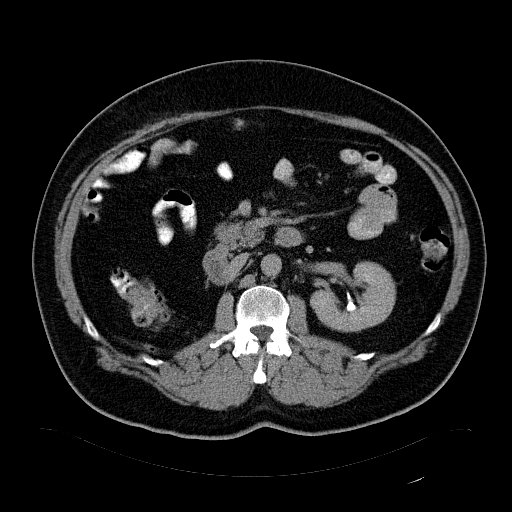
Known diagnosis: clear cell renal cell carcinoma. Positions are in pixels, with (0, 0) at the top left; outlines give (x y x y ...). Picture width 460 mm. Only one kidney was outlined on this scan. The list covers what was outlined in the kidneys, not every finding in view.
[{"finding": "left kidney", "details": "79 mm in long axis", "outline": "(373 262 388 271 394 282 395 300 390 313 376 325 356 331 332 329 318 320 311 307 311 294 327 284 340 302 341 310 347 305 347 291 357 305 354 292 360 295 363 288 357 286 353 289 346 283 342 285 336 281 344 275 351 275 358 263)"}]
Contrast-enhanced CT (delayed phase), axial slice, soft-tissue window (W 360, L 60).